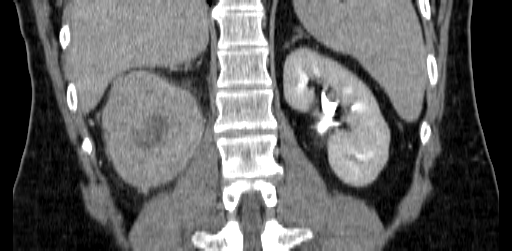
Contrast-enhanced CT (delayed phase), coronal reformat, soft-tissue window (W 360, L 60).
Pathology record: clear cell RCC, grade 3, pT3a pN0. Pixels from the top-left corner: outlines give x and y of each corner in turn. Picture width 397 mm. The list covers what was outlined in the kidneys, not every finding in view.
The region outlined for the tumor in the right kidney is seen; <outline>142 68 190 90 205 120 201 140 188 166 167 185 154 186 146 192 139 192 135 187 124 182 114 169 104 147 101 123 102 110 112 80 129 71</outline>. The left kidney is seen; <outline>309 48 338 62 363 81 372 94 389 129 390 140 386 163 369 185 350 186 342 182 330 166 323 131 309 113 291 108 284 98 283 65 285 58 295 49</outline>.